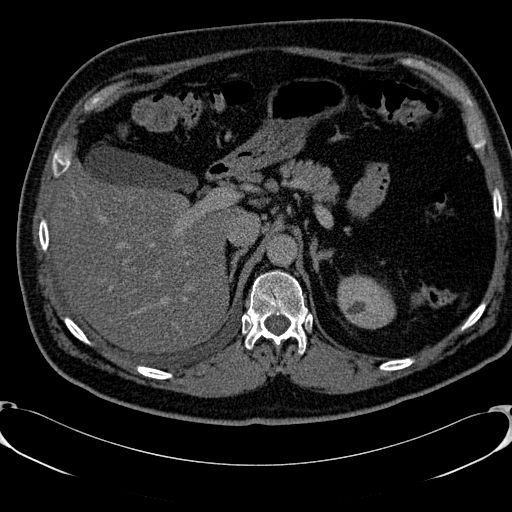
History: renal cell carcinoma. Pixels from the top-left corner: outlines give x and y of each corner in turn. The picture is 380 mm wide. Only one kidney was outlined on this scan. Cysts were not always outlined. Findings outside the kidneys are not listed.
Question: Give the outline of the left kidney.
Answer: <outline>360 274 385 285 396 308 392 321 380 327 368 328 348 321 336 300 341 278</outline>, 49 × 37 mm.
Axial slice of a venous-phase CT, soft-tissue window.